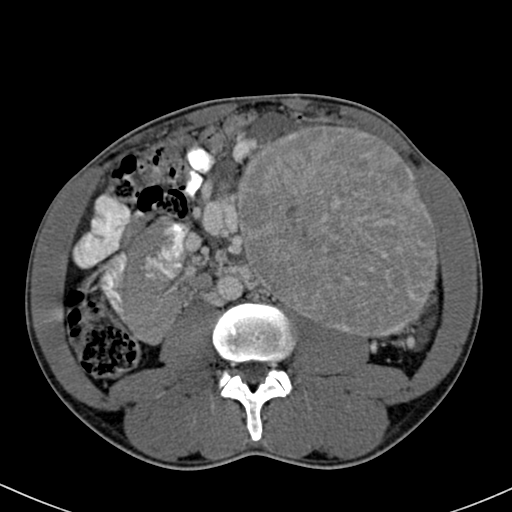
Picture 1: Axial slice of a contrast-enhanced CT, soft-tissue window.
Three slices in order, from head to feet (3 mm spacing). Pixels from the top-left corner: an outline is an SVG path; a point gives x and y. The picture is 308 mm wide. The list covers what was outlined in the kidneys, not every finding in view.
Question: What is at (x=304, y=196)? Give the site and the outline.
Answer: Region outlined for the tumor in the left kidney; outline M305 126H334L370 133L387 143L402 157L432 219L438 264L433 291L417 321L398 333L382 337H364L322 326L285 307L259 284L245 257L244 238L239 226L238 195L245 167L264 144Z.
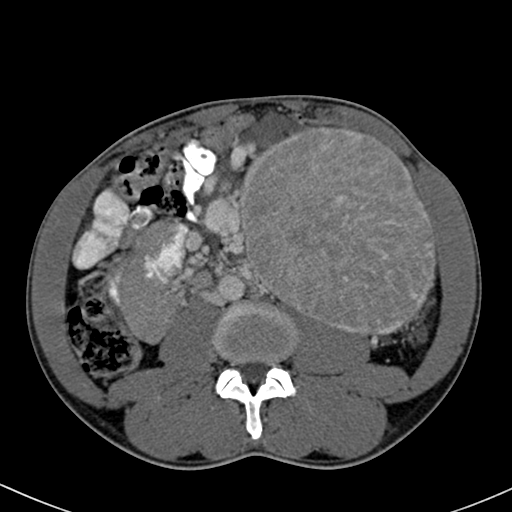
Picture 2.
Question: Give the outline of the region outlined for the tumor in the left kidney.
Answer: Outline M308 127L343 128L377 138L397 154L408 171L415 195L427 212L432 225L434 241L433 286L412 321L403 324L397 331L389 333L346 332L314 321L295 311L274 297L255 278L245 252L239 202L244 178L255 159L272 144Z.
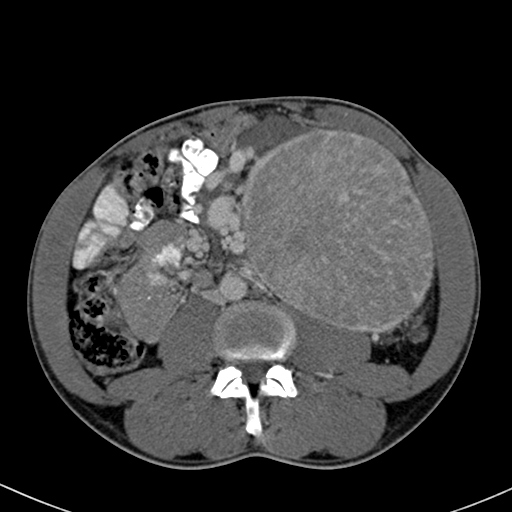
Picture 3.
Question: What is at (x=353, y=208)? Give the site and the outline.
Answer: Region outlined for the tumor in the left kidney; outline M315 128L353 132L382 144L402 164L432 232L434 264L432 283L423 303L413 314L393 329L380 332L352 331L319 321L275 296L255 274L247 256L242 199L249 174L255 164L278 144Z.
Pathology of the tumor in the left kidney: chromophobe RCC.